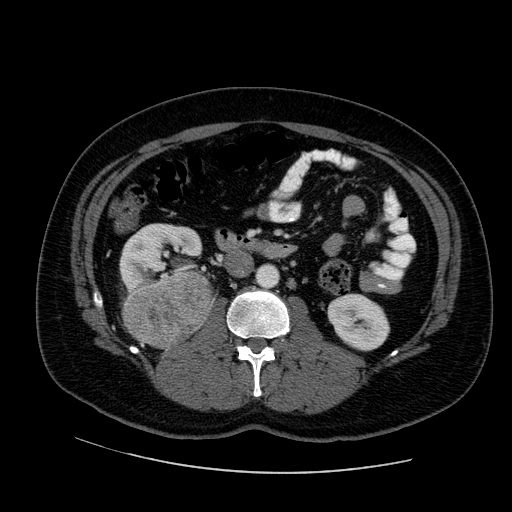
Contrast-enhanced CT, axial slice, soft-tissue window (W 450, L 110).
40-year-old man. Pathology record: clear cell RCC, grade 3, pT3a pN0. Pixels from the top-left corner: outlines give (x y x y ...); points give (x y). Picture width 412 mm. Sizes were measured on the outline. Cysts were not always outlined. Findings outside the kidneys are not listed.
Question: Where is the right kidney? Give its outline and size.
Answer: Outline (165 223 189 227 198 233 202 250 199 258 191 259 201 267 201 273 191 269 177 270 169 276 146 282 128 294 121 280 118 265 125 242 134 232 148 224), 75 × 54 mm.
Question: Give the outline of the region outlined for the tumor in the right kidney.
Answer: Outline (190 270 199 271 212 286 212 305 206 320 185 341 171 348 159 349 142 343 125 328 121 314 123 302 127 295 140 285 169 277 177 271).
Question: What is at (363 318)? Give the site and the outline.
Answer: Left kidney, 54 × 41 mm, about 180 HU; outline (343 295 363 295 377 304 389 325 389 332 382 344 374 349 364 350 346 344 336 335 328 318 327 311 331 301).